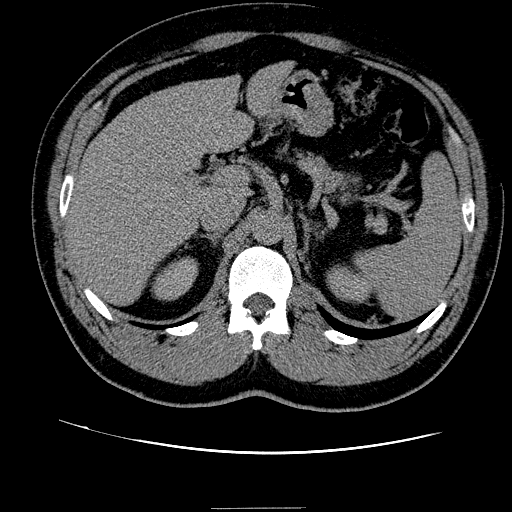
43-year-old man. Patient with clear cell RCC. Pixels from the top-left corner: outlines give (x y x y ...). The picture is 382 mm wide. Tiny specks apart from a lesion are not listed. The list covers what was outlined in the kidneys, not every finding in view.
The right kidney is seen (4.1 × 2.5 cm); outline (189 256 195 258 198 268 197 274 185 294 169 301 160 300 154 296 151 290 153 282 163 267 181 257). Left kidney: 3.8 × 2.5 cm; outline (336 264 343 264 359 272 370 284 369 297 365 302 359 303 347 302 337 298 327 284 326 271).
Axial slice of a contrast-enhanced CT (delayed phase), soft-tissue window (W 300, L 70), mean of 5 thin slices.